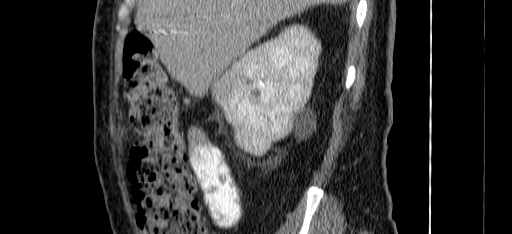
Contrast-enhanced CT, sagittal reformat, soft-tissue window (W 360, L 60).
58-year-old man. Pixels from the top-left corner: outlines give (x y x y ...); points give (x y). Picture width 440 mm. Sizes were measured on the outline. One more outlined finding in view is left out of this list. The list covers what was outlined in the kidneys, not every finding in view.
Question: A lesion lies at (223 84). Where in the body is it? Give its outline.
Answer: Edge of the mass in the right kidney, 2.7 cm in long axis; outline (222 75 226 75 235 79 238 86 232 97 220 104 216 104 213 102 211 97 210 87 218 77).
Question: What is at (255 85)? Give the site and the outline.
Answer: Right kidney, 12.3 × 7.5 cm; outline (294 23 306 24 320 40 321 46 311 95 304 107 292 112 291 132 274 143 263 156 252 156 235 145 229 124 218 106 232 97 238 86 235 79 223 74 247 51 276 36 285 26).
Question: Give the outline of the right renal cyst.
Answer: Outline (307 107 315 115 315 129 308 137 299 140 294 135 290 118 292 112 298 112 302 108), 3.0 × 2.3 cm.